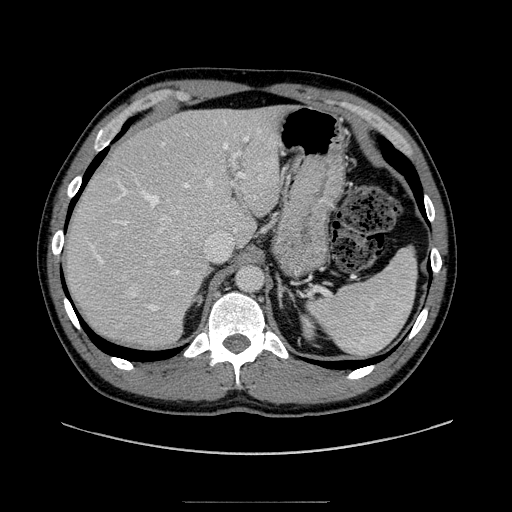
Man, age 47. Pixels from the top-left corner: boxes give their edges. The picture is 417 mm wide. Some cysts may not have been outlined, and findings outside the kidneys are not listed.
FINDINGS: Left kidney: 23 × 11 mm; box (left=300, top=315, right=315, bottom=340).
Axial slice of a contrast-enhanced CT, soft-tissue window.